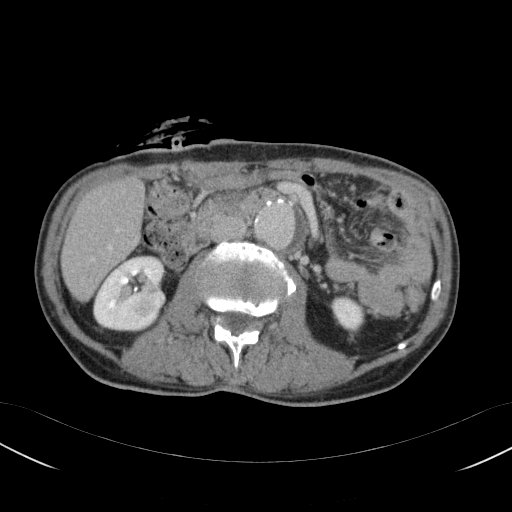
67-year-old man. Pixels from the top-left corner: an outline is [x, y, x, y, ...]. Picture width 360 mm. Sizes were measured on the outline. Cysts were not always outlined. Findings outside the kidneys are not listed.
- Right kidney: 6.2 × 4.6 cm; outline [132, 257, 156, 257, 164, 270, 161, 288, 164, 301, 156, 320, 137, 331, 118, 331, 99, 325, 93, 314, 94, 300, 110, 272]
- Outer part of the region outlined for the mass in the middle part of the right kidney: outline [142, 301, 147, 301, 150, 307, 145, 315, 141, 315, 134, 309]
- Left kidney: 2.9 × 2.1 cm; outline [337, 296, 347, 296, 355, 300, 363, 308, 364, 322, 356, 332, 351, 332, 344, 329, 334, 317, 331, 303]
Contrast-enhanced CT, axial slice, soft-tissue window.